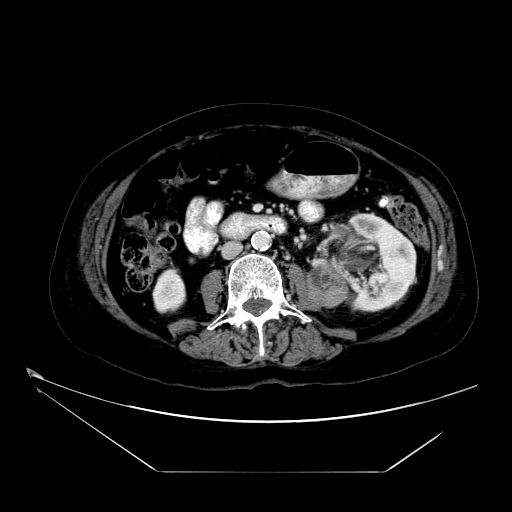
Picture 1: Contrast-enhanced CT, axial slice, soft-tissue window.
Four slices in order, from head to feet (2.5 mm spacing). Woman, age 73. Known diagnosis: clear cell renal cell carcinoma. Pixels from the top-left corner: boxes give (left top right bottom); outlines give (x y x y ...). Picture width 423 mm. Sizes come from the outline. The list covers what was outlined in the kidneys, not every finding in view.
The right kidney is seen (38 × 28 mm); outline (174 269 178 271 182 279 185 300 178 309 160 312 156 310 154 306 153 289 163 271). The outer part of the region outlined for the tumor in the left kidney is seen; outline (339 226 348 226 356 241 354 245 345 247 348 257 342 261 347 269 349 301 330 308 316 308 308 299 307 273 315 263 333 257 338 250 334 243 335 231). Left kidney: 83 × 60 mm; outline (371 212 391 223 413 243 416 253 416 277 407 293 388 308 374 311 354 310 350 306 347 269 343 262 349 257 345 248 355 245 357 241 348 223 357 213).
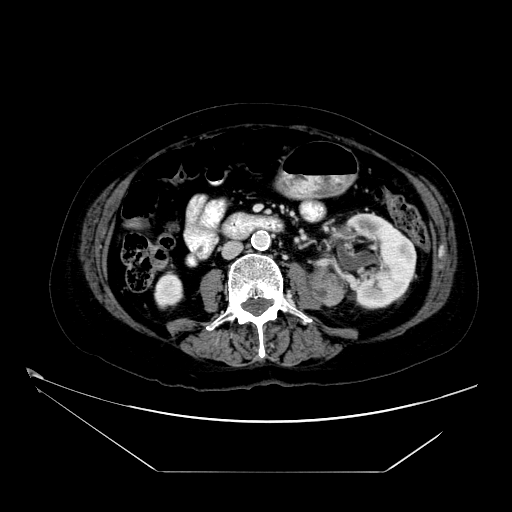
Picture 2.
The right kidney is seen (32 × 25 mm); outline (172 272 178 276 182 283 182 299 175 305 162 309 158 307 154 299 154 291 156 283 165 273). The picture shows the edge of the region outlined for the tumor in the left kidney (part 1 of 2), outline (319 264 328 265 330 270 338 273 347 283 343 297 338 303 332 306 321 304 311 295 309 276). The edge of the region outlined for the tumor in the left kidney (part 2 of 2) is seen; outline (345 228 348 231 341 236 343 243 340 251 342 259 339 260 339 252 334 245 334 242 339 229). The left kidney is seen (82 mm in long axis); outline (357 213 374 213 392 223 408 237 416 252 415 270 408 290 385 307 368 309 359 306 354 292 336 266 338 252 339 260 343 259 340 251 344 241 341 236 349 231 345 224).
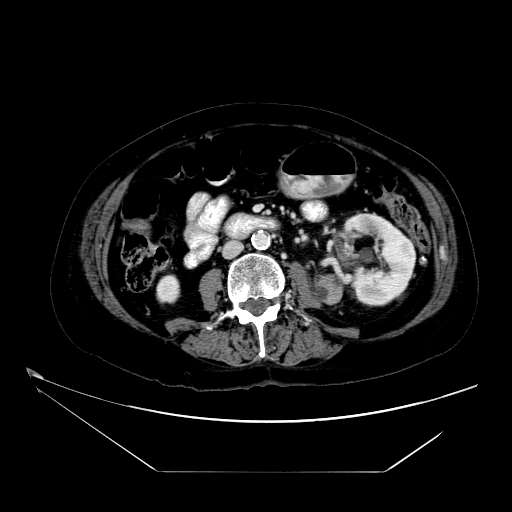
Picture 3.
The picture shows the right kidney, 26 × 22 mm; outline (171 274 179 282 180 295 172 303 161 303 156 298 156 286 163 276). Edge of the region outlined for the tumor in the left kidney (part 1 of 2): outline (333 274 340 277 342 283 342 291 339 301 329 304 314 297 313 286 316 275). The picture shows the edge of the region outlined for the tumor in the left kidney (part 2 of 2), outline (341 238 342 244 337 251 336 250 335 244 336 241). The picture shows the left kidney, 80 × 65 mm; outline (358 213 374 213 408 237 415 250 416 259 406 289 384 305 370 306 360 302 340 275 337 252 343 244 343 226 346 219).
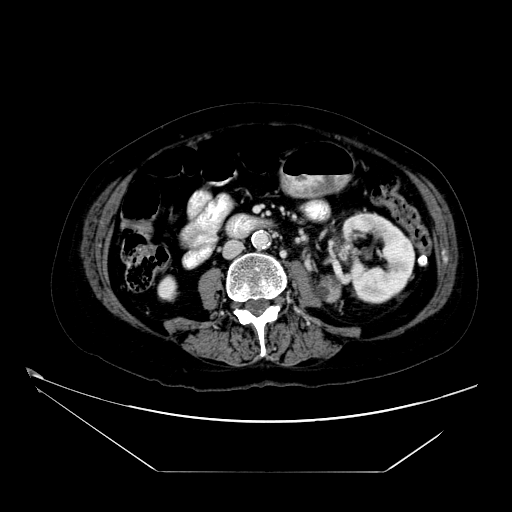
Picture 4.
The picture shows the right kidney, 22 × 18 mm; outline (166 276 172 276 177 285 177 294 173 300 162 300 157 292 157 287 160 281). Edge of the region outlined for the tumor in the left kidney (part 1 of 2): outline (329 275 335 277 339 282 339 297 338 300 332 301 321 299 314 291 321 278). The picture shows the edge of the region outlined for the tumor in the left kidney (part 2 of 2), box (338 243 341 249). The picture shows the left kidney, 78 × 62 mm; outline (360 212 376 213 398 227 408 237 415 254 413 269 405 288 381 303 360 300 343 274 348 271 349 267 340 259 343 223 350 216).